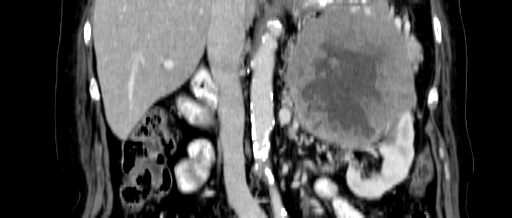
TECHNIQUE: Coronal reformat of a contrast-enhanced CT, soft-tissue window (W 300, L 70).
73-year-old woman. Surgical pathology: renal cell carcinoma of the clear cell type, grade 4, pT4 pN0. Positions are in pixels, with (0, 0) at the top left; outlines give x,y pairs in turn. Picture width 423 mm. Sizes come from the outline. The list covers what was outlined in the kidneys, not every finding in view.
FINDINGS:
1. Region outlined for the mass in the left kidney: outline (334,6,354,12,378,9,383,13,398,37,397,41,389,43,384,48,382,77,384,86,389,91,414,94,416,102,408,114,403,115,376,141,366,147,346,149,338,159,335,156,336,149,330,144,322,144,316,137,302,129,297,120,292,94,285,80,287,58,295,47,298,31,326,9).
2. Left kidney: outline (409,113,413,119,414,155,408,175,378,199,364,199,355,195,347,184,347,165,342,162,341,154,346,149,366,148,376,141).